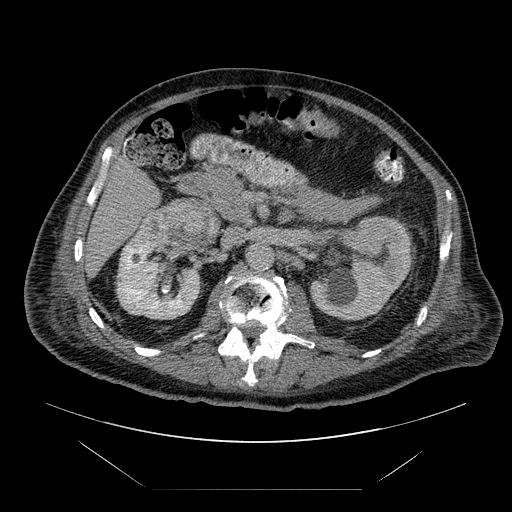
Picture 1: Contrast-enhanced CT, axial slice, soft-tissue window (W 360, L 60).
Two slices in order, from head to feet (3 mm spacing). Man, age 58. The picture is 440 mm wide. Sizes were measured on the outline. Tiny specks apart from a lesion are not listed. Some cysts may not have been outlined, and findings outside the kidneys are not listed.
A right renal cyst is seen (10 × 9 mm). The picture shows the right kidney, 88 × 79 mm. A right renal mass is seen (68 × 46 mm). The outer part of the left renal cyst (part 1 of 2) is seen (34 mm in long axis). The outer part of the left renal cyst (part 2 of 2) is seen (22 × 14 mm). The picture shows the left kidney.
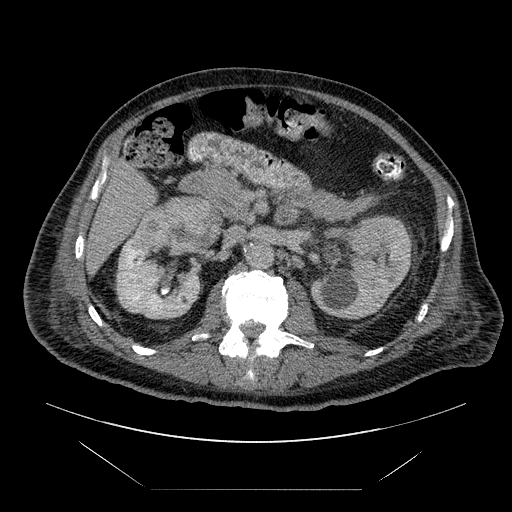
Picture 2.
The picture shows the outer part of the right renal cyst, 7 mm in long axis. The picture shows the right kidney, 86 mm in long axis. Right renal mass: 72 mm in long axis. A left renal cyst (part 1 of 2) is seen (38 × 33 mm). The picture shows a left renal cyst (part 2 of 2), 34 mm in long axis. The picture shows the left kidney.